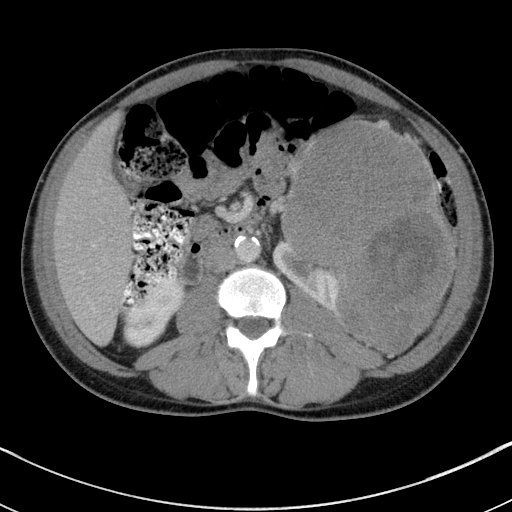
Picture 1: Axial slice of a venous-phase CT, soft-tissue window (W 350, L 50).
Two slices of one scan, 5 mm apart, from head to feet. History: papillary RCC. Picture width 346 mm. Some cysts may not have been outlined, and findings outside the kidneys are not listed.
- Right kidney: about 130 HU
- Left kidney
- Left renal mass: 163 × 109 mm, about 50 HU
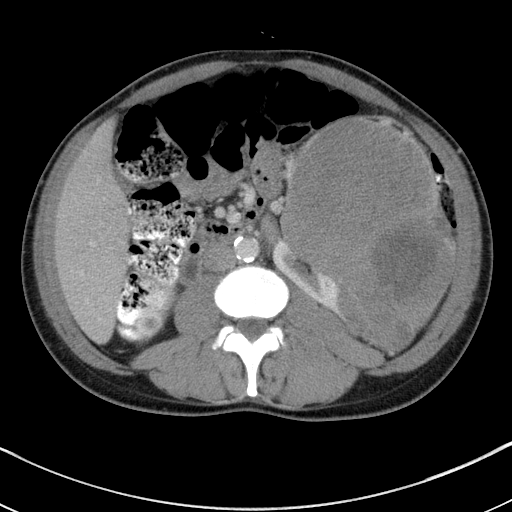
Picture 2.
- Right kidney: about 110 HU
- Left kidney
- Left renal mass: 162 × 110 mm, mean 50 HU